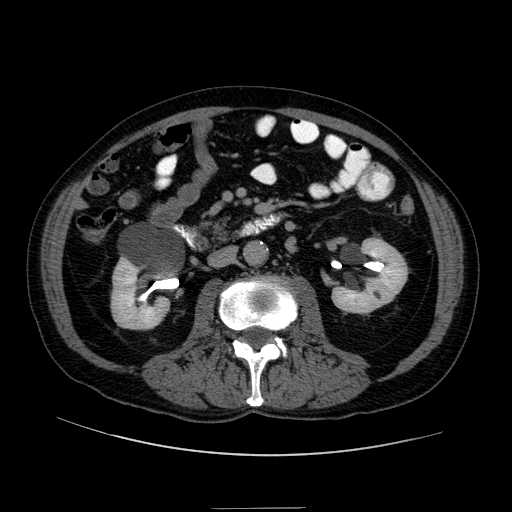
Picture 1: Axial slice of a contrast-enhanced CT, soft-tissue window (W 450, L 110).
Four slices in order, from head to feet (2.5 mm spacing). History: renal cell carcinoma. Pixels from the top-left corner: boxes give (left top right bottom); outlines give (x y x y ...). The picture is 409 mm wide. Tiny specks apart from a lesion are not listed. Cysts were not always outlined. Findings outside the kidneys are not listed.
Right kidney: 65 mm in long axis; outline (120 255 134 267 151 277 177 274 176 291 174 297 170 297 170 309 160 324 153 329 121 328 113 319 110 310 110 292 113 270). Right renal cyst: 57 × 41 mm, averaging 20 HU; outline (142 222 150 223 158 229 174 230 183 242 182 267 175 275 149 275 118 253 117 244 120 234 127 227). The picture shows the left kidney, 68 mm in long axis; outline (371 237 383 239 403 255 409 270 406 283 395 299 369 314 343 312 331 299 331 278 343 285 346 281 344 272 350 272 359 280 359 276 366 273 360 263 343 262 342 268 336 269 343 258 357 250 364 239).
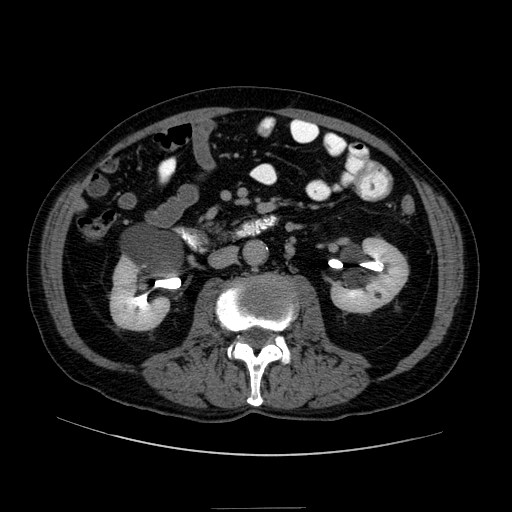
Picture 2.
The right kidney is seen (66 × 60 mm); outline (121 254 151 276 179 273 176 293 170 298 169 311 152 330 119 328 110 314 108 295 113 285 112 275). Right renal cyst: 56 mm in long axis, averaging 25 HU; outline (137 223 147 223 158 230 176 232 182 243 183 252 179 272 171 275 152 275 138 268 121 253 119 242 122 233). The left kidney (part 1 of 2) is seen; box (335 262 343 270). The picture shows the left kidney (part 2 of 2), 70 × 52 mm; outline (381 238 406 257 409 270 407 282 391 301 371 313 346 313 331 300 331 278 342 280 344 272 359 267 356 262 345 261 343 259 360 246 363 239).
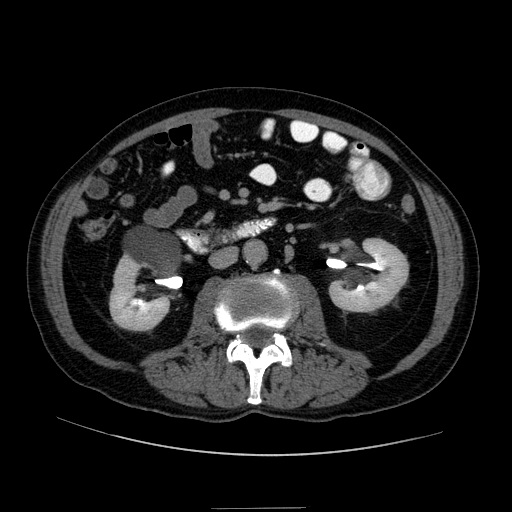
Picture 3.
Right kidney: 66 mm in long axis; outline (124 253 135 263 147 268 142 269 136 278 137 285 153 283 152 278 148 277 150 269 160 275 176 271 175 298 170 300 167 314 151 330 123 329 117 327 111 317 108 302 113 273). The picture shows a right renal cyst, 50 mm in long axis, averaging 20 HU; outline (138 225 146 225 160 233 169 233 175 236 179 242 181 260 176 270 168 274 159 274 135 263 123 250 124 239 127 231). The left kidney is seen (70 × 52 mm); outline (369 238 383 239 396 246 407 257 407 284 391 303 373 313 343 311 332 303 328 287 333 270 346 254 355 249 361 249 362 240).
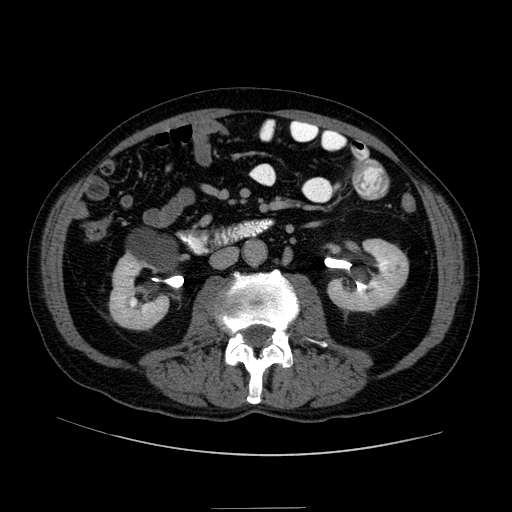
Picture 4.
The right kidney is seen (66 × 57 mm); outline (126 251 137 261 158 271 156 275 165 278 167 273 175 270 176 294 170 300 166 314 148 330 121 327 109 313 112 272 118 259). Right renal cyst or adjoining cysts: 47 × 30 mm, averaging 20 HU; outline (145 227 158 234 166 235 175 239 178 255 176 269 171 272 163 272 137 261 126 250 126 241 132 230). Left kidney: 71 mm in long axis; outline (365 239 382 239 396 245 407 256 408 271 405 284 391 303 373 312 345 311 333 303 327 293 327 285 332 269 355 247 360 247).